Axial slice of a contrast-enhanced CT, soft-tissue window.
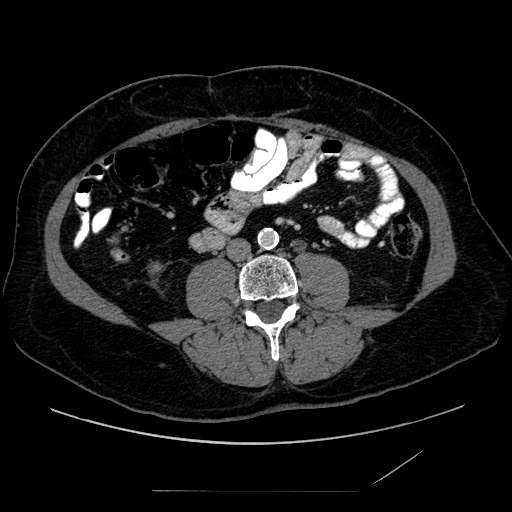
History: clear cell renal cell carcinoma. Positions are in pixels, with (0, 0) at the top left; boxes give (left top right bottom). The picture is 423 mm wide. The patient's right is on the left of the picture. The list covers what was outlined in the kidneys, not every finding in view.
FINDINGS: The picture shows the right kidney, 12 × 9 mm; box (150 262 162 274).